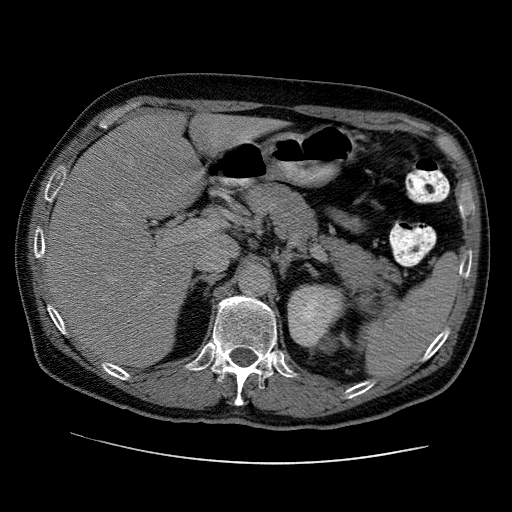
Delayed-phase CT, axial slice, soft-tissue window.
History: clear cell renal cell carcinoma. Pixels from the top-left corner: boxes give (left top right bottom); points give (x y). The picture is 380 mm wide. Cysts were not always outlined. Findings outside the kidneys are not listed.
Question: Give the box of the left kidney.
Answer: Box (287 284 346 348), 5.3 × 3.9 cm.
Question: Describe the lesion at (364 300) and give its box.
Answer: Edge of the mass in the left kidney, 1.9 × 1.6 cm; box (356 289 377 314).